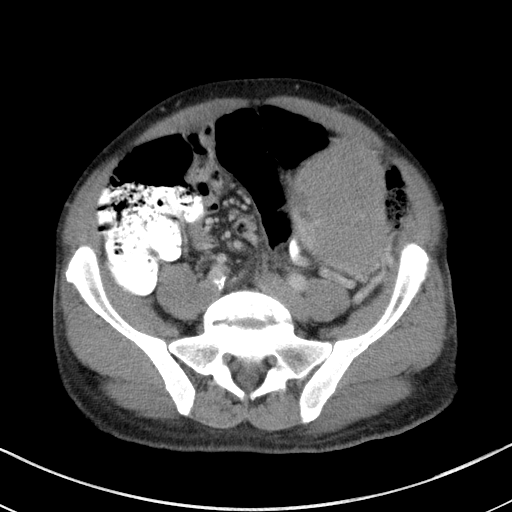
Picture 1: Venous-phase CT, axial slice, soft-tissue window.
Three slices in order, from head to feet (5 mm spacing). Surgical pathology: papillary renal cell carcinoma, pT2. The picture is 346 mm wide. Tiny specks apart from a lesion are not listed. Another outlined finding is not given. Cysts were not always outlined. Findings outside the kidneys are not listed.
Mass in the left kidney: 9.6 cm in long axis.
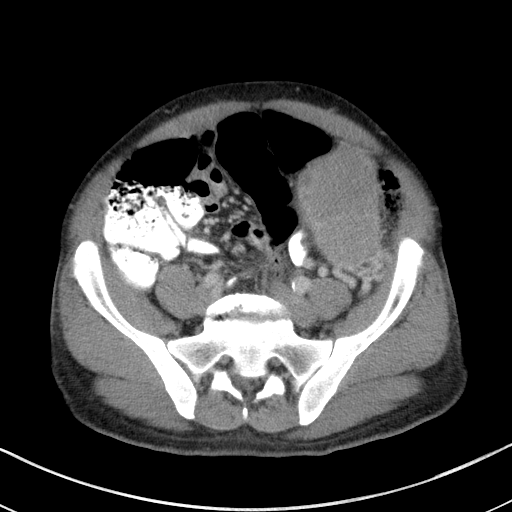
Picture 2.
The picture shows the edge of the mass in the left kidney, 7.6 cm in long axis.
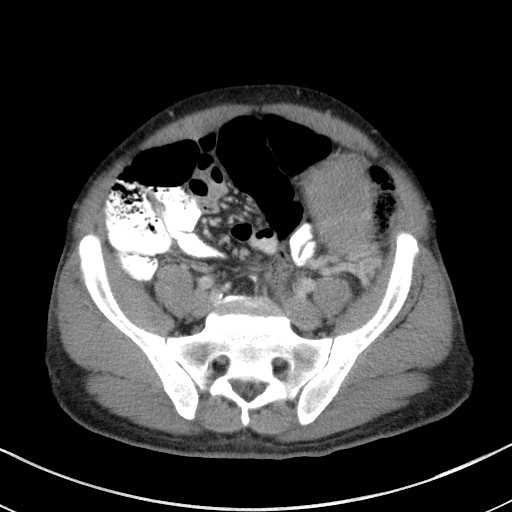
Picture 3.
The picture shows the edge of the mass in the left kidney, 3.3 × 1.8 cm.